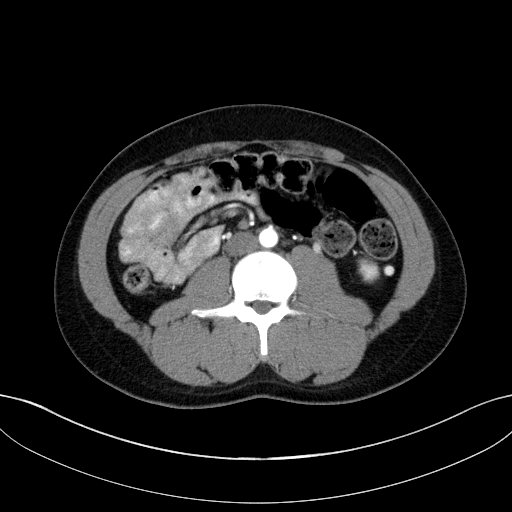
Axial slice of a contrast-enhanced CT (arterial phase), soft-tissue window (W 350, L 50).
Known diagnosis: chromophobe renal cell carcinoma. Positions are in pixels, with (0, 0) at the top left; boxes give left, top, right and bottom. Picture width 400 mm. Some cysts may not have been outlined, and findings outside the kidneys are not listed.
[{"finding": "left kidney", "details": "22 mm in long axis", "box": "<box>357 257 379 282</box>"}]